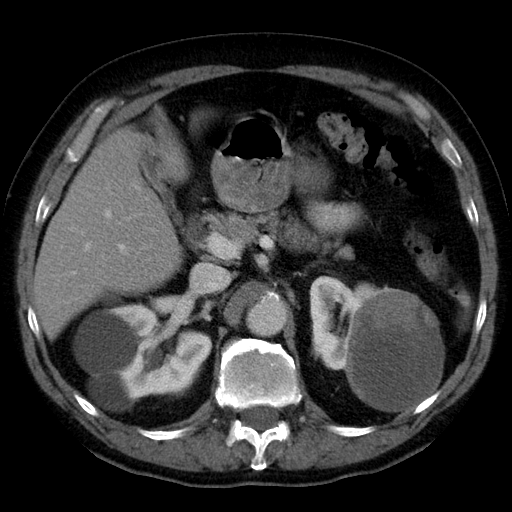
Picture 1: Venous-phase CT, axial slice, soft-tissue window (W 450, L 110).
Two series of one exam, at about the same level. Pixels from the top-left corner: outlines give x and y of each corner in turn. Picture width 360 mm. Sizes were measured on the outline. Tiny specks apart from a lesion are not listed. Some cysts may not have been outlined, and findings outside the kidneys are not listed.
FINDINGS:
1. The picture shows a cyst or adjoining cysts in the right kidney, 7.4 × 4.6 cm, mean 15 HU; <outline>105 308 127 321 138 340 137 351 132 363 119 372 128 388 131 404 128 409 118 412 103 409 88 393 87 386 91 374 79 364 74 350 74 341 80 324 92 311</outline>.
2. The right kidney is seen; <outline>172 296 175 300 177 311 187 322 180 326 179 330 190 328 206 334 211 341 210 352 188 388 174 394 148 395 133 400 120 372 133 362 138 350 138 335 127 321 113 313 110 308 132 303 151 305 158 298</outline>.
3. The picture shows the left kidney, <outline>319 276 335 277 352 288 364 282 387 288 370 295 353 312 349 324 345 366 342 369 335 370 325 367 312 348 309 290 311 283</outline>.
4. A left renal mass is seen (8.8 cm in long axis, mean 40 HU); <outline>388 288 415 294 433 311 444 348 442 374 436 388 409 411 390 412 376 409 358 398 344 371 354 312 370 295</outline>.
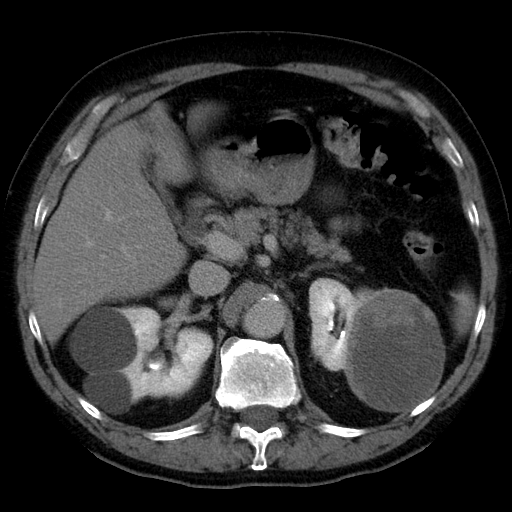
Picture 2: Axial slice of a delayed-phase CT, soft-tissue window (W 450, L 110).
FINDINGS:
1. The right kidney is seen (7.9 × 7.3 cm); <outline>142 305 156 309 163 319 170 315 170 307 181 308 188 312 192 321 190 324 202 328 211 335 212 352 201 377 188 393 174 398 146 397 132 403 132 385 124 370 137 353 138 340 129 320 116 307</outline>.
2. The left kidney is seen; <outline>320 277 337 279 352 290 362 287 378 290 369 293 353 312 343 342 343 366 338 371 327 370 310 351 308 290 310 283</outline>.
3. A left renal mass is seen (8.9 × 7.3 cm, about 40 HU); <outline>386 288 412 293 433 311 445 348 443 369 435 391 406 412 378 410 359 400 343 372 343 342 353 312 369 293</outline>.
Mean attenuation of the left renal mass: 40 HU on picture 1 (venous phase) and 40 HU on picture 2 (delayed phase).
IMPRESSION: The left renal mass proved to be papillary renal cell carcinoma.